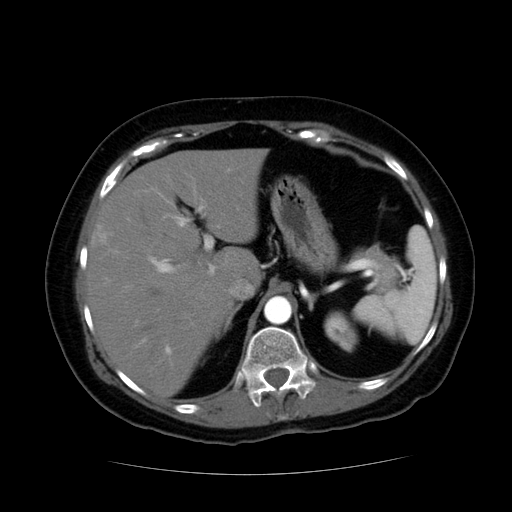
Picture 1: Axial slice of a contrast-enhanced CT, soft-tissue window.
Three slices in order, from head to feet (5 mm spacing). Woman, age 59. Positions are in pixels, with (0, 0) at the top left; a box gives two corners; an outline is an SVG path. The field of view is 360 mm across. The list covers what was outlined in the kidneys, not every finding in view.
- Left kidney: 32 × 20 mm; outline M337 310L343 312L354 326L357 341L352 351L342 349L325 334L323 325L326 315L330 312Z
- Outer part of the mass in the left kidney: 30 × 24 mm; outline M375 252H382L394 260L399 272V285L394 290L387 293L375 292L370 287L372 272L370 256Z
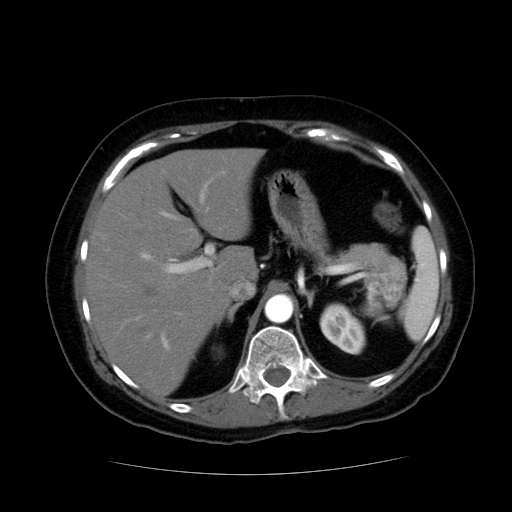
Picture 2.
- Right kidney: 4 mm in long axis; box x1=218 y1=349 x2=221 y2=353
- Left kidney: 42 × 26 mm; outline M333 302L341 303L348 306L353 314L361 320L364 325L366 338L365 347L362 353L352 354L344 352L323 336L319 321L321 312L327 304Z
- Mass in the left kidney: 47 × 31 mm; outline M371 246H384L403 264L405 290L398 306L393 309L375 310L366 299L362 281V261Z
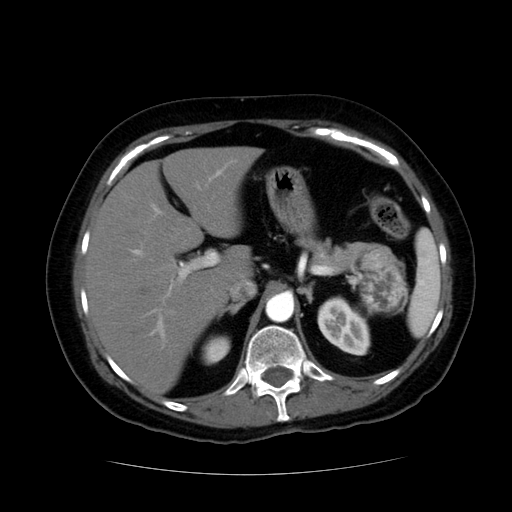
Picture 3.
- Right kidney: 26 mm in long axis; outline M212 335H227L230 340V347L226 355L217 363L209 365L203 364L200 358V353L202 351L200 349L205 339Z
- Left kidney: 48 × 31 mm; outline M340 295L367 316L370 346L367 354L355 355L344 352L323 337L317 315L323 301Z
- Mass in the left kidney: 52 × 36 mm; outline M371 244L389 247L403 263L409 290L403 306L395 314L365 315L362 313L364 310L360 305L357 288V265L360 255Z
The mass in the left kidney proved to be clear cell RCC.